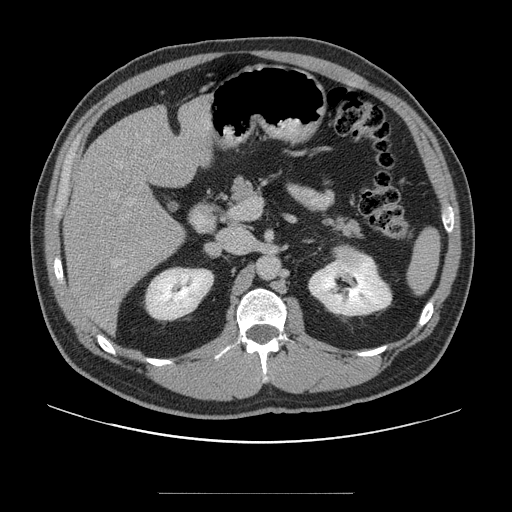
Picture 1: Contrast-enhanced CT, axial slice, soft-tissue window (W 400, L 40).
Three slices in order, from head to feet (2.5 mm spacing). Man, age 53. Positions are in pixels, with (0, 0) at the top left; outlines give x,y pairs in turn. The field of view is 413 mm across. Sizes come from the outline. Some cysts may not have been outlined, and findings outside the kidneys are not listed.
- Right kidney: 63 × 41 mm, about 155 HU; outline (178,266,205,268,213,272,214,280,211,288,190,313,175,320,161,321,153,318,145,310,143,301,146,288,153,276,160,272)
- Tumor in the left kidney: 28 mm in long axis, averaging 105 HU; outline (346,244,353,246,362,252,363,259,360,267,351,270,339,269,332,256,331,251,332,248,337,245)
- Left kidney: 69 × 53 mm; outline (363,252,371,256,377,264,380,276,390,285,392,296,390,305,385,309,344,317,326,311,320,301,312,297,308,284,314,272,333,261,340,270,352,271,360,267)
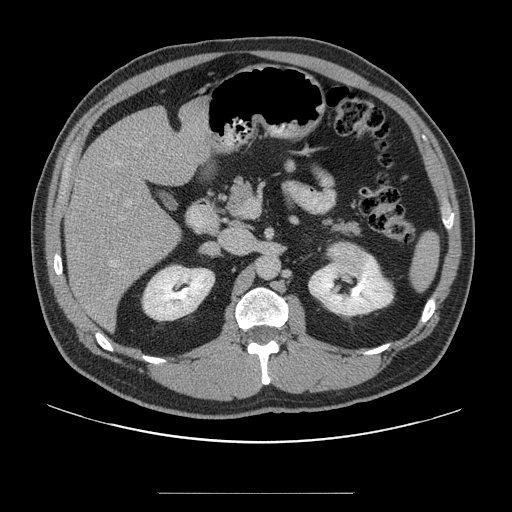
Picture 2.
- Right kidney: 65 mm in long axis, about 155 HU; outline (178,264,189,268,202,267,214,272,214,284,191,313,171,321,158,321,143,311,141,298,146,285,155,272,166,266)
- Tumor in the left kidney: 35 mm in long axis, averaging 105 HU; outline (338,241,345,241,364,248,366,257,363,270,357,274,339,271,325,256,327,245)
- Left kidney: averaging 160 HU; outline (366,252,373,255,394,287,392,301,387,307,347,318,328,311,310,293,308,283,310,276,329,262,339,272,357,275,365,268)
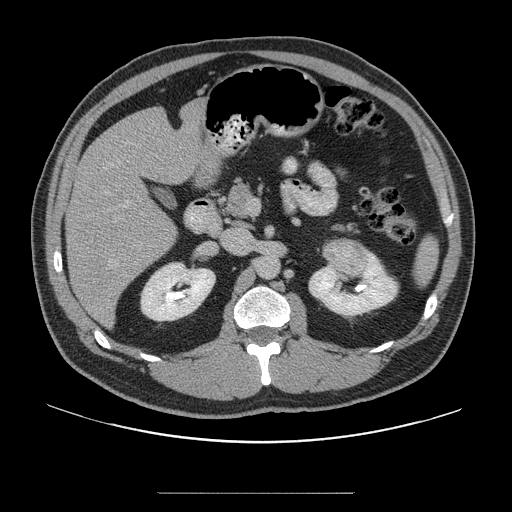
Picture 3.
- Right kidney: 68 × 45 mm, about 155 HU; outline (179,261,187,268,193,265,214,272,216,279,202,304,188,315,177,320,160,322,146,317,140,310,140,293,153,272,168,263)
- Tumor in the left kidney: 40 × 30 mm, about 100 HU; outline (345,238,357,241,364,245,369,254,369,262,364,272,358,276,351,276,336,271,328,266,323,256,323,247,325,241)
- Left kidney: about 150 HU; outline (368,250,380,259,399,285,396,297,388,304,347,318,330,311,312,297,308,284,312,272,326,264,334,271,351,277,362,274,370,262)
Tissue diagnosis of the tumor in the left kidney: clear cell renal cell carcinoma.